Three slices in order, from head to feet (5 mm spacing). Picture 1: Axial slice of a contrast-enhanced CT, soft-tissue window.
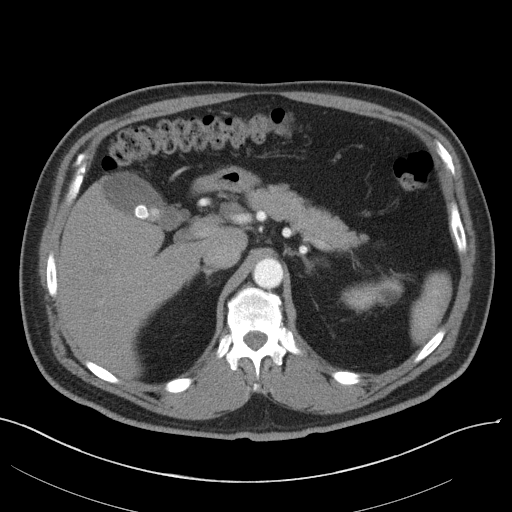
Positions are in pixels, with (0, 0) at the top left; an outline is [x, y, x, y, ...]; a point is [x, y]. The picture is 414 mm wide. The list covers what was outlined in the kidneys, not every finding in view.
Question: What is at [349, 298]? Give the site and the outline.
Answer: Left kidney; outline [388, 277, 397, 278, 403, 288, 401, 293, 394, 288, 382, 287, 379, 292, 384, 304, 376, 303, 359, 312, 341, 300, 342, 292, 346, 288, 365, 282, 377, 283].
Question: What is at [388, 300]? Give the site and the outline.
Answer: Left renal cyst, 18 × 14 mm; outline [382, 288, 389, 288, 399, 291, 400, 294, 396, 300, 389, 304, 385, 304, 382, 302, 379, 292].
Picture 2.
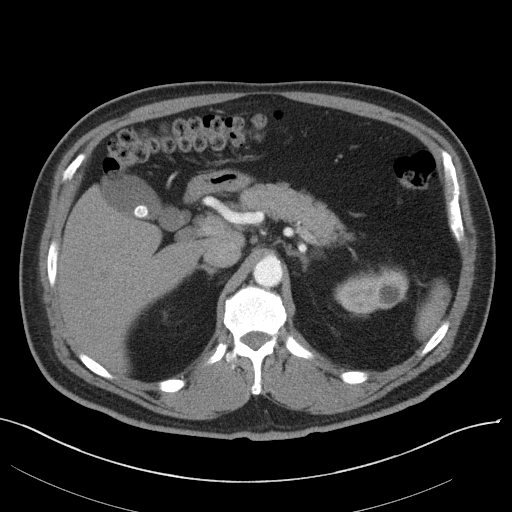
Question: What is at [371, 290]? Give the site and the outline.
Answer: Left kidney, 61 × 33 mm; outline [383, 268, 400, 270, 407, 278, 403, 300, 389, 308, 378, 308, 370, 313, 352, 313, 343, 308, 334, 295, 335, 288, 349, 277, 362, 273, 378, 273].
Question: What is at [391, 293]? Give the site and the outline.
Answer: Left renal cyst, 19 × 17 mm; outline [383, 285, 389, 285, 398, 288, 399, 292, 398, 300, 391, 303, 386, 303, 380, 301, 379, 289].
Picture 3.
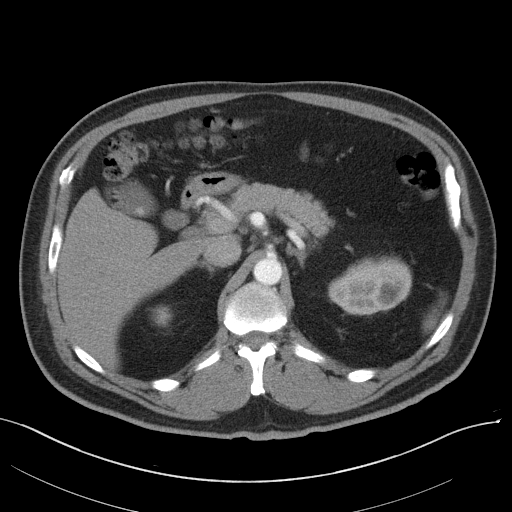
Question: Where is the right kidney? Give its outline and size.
Answer: Outline [161, 305, 168, 306, 172, 316, 168, 325, 160, 326, 155, 324, 152, 318, 151, 309], 18 mm in long axis.
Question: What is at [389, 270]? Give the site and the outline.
Answer: Left kidney, 70 × 45 mm; outline [396, 257, 407, 264, 411, 274, 411, 286, 405, 299, 387, 310, 369, 314, 347, 313, 328, 296, 329, 282, 349, 266, 365, 258].
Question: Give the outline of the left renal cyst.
Answer: Outline [383, 284, 389, 284, 397, 289, 397, 296, 390, 302, 382, 300, 380, 297, 380, 288], 16 × 15 mm.